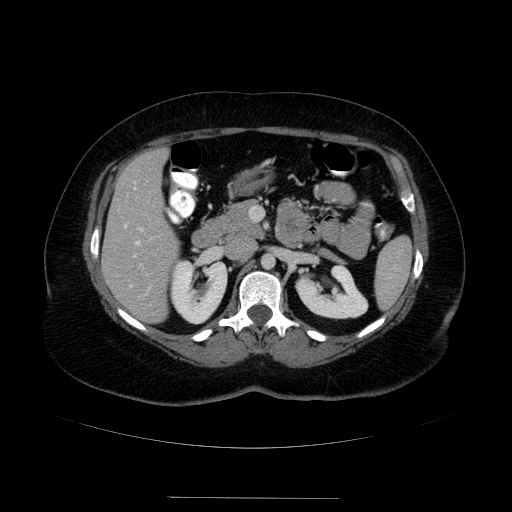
Picture 1: Axial slice of a contrast-enhanced CT, soft-tissue window (W 450, L 110).
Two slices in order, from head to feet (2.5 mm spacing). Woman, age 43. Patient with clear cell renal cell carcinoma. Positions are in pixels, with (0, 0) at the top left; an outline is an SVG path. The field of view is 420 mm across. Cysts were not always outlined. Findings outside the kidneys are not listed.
The right kidney is seen (5.7 × 4.7 cm); outline M181 260L198 265L222 262L226 267L227 283L217 308L203 322H188L177 313L170 297L175 265Z. The picture shows the left kidney, 6.4 × 4.5 cm, mean 200 HU; outline M341 265L351 274L358 290L367 300L368 308L363 314L355 317L333 318L315 314L301 300L295 283L300 275L306 273H312L315 280L319 283L325 276L331 282H336L330 272L332 266Z.
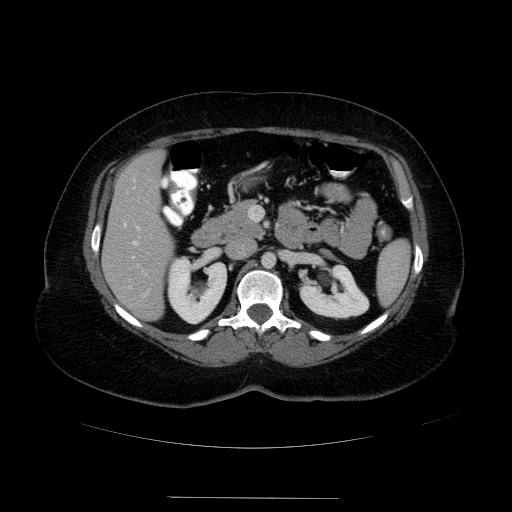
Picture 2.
Right kidney: 5.8 × 5.0 cm; outline M183 256L190 261L206 266L221 262L227 272L226 285L218 304L196 324L188 323L177 314L167 295L170 264Z. The left kidney is seen (6.0 cm in long axis); outline M337 264L343 265L367 297L368 309L362 314L345 318L316 314L303 302L299 285L307 278L319 283V275L327 274L329 268Z.